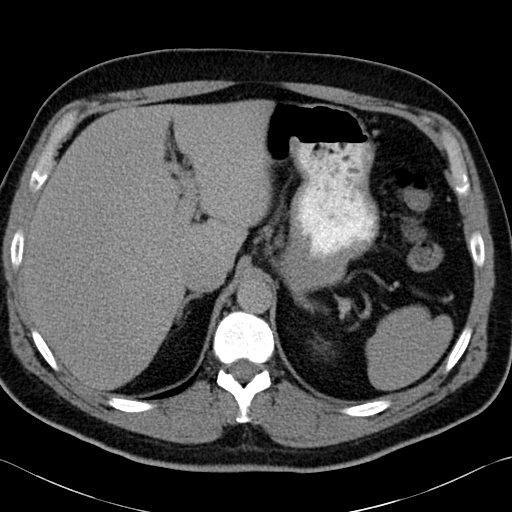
Picture 1: Axial slice of a contrast-enhanced CT (delayed phase), soft-tissue window (W 350, L 50).
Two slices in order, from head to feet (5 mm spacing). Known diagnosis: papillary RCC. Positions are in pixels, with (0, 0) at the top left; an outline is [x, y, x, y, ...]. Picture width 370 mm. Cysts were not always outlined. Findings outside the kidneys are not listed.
[{"finding": "left kidney", "outline": "[323, 341, 325, 341, 328, 342, 329, 344, 327, 346, 327, 349, 322, 351, 320, 351, 314, 348, 314, 346, 314, 344, 317, 346, 321, 346, 322, 345]"}]
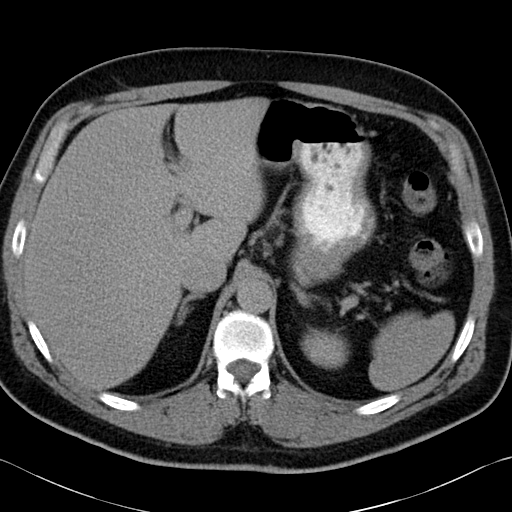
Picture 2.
[{"finding": "left kidney", "details": "37 × 28 mm, averaging 45 HU", "outline": "[308, 328, 326, 330, 337, 333, 346, 340, 348, 351, 346, 361, 335, 367, 325, 367, 311, 362, 304, 354, 301, 344]"}]